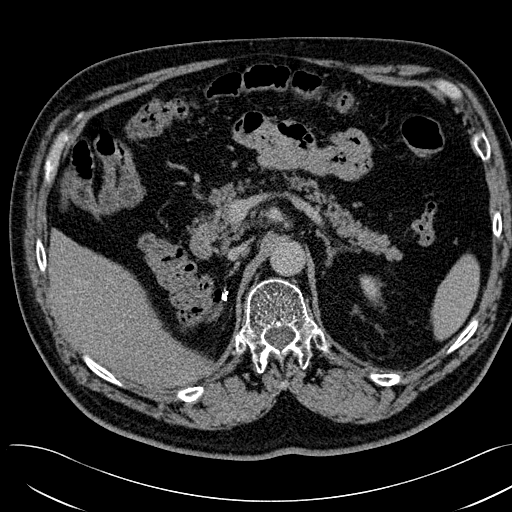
Picture 1: Delayed-phase CT, axial slice, soft-tissue window (W 350, L 50).
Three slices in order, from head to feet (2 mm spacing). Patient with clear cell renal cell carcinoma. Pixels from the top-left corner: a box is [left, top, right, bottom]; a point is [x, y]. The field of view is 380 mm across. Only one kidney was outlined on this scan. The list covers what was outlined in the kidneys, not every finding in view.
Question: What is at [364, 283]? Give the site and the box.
Answer: Left kidney, 23 × 14 mm; box [360, 275, 380, 303].
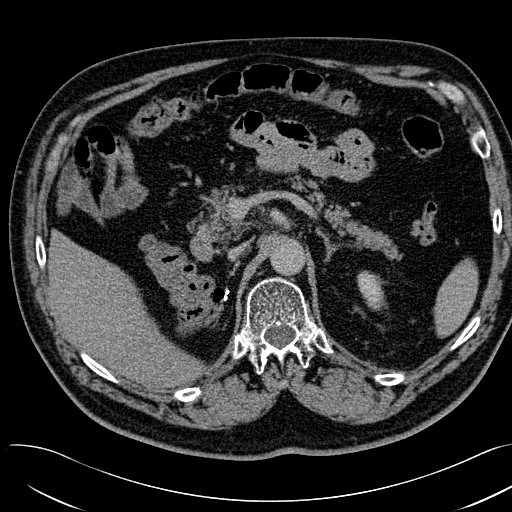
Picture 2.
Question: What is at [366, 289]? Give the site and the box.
Answer: Left kidney, 32 × 18 mm; box [357, 271, 385, 310].
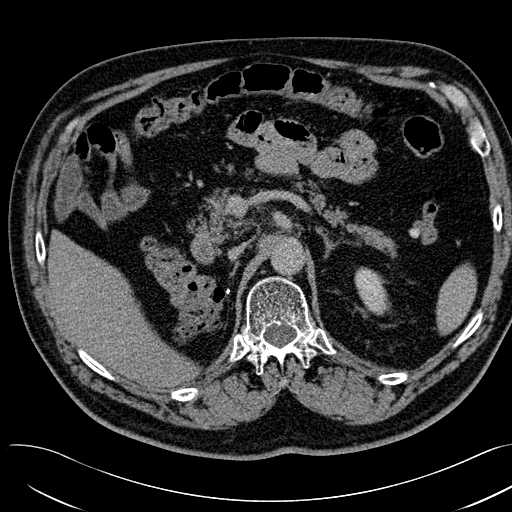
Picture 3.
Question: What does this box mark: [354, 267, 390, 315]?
Answer: Left kidney, 40 × 21 mm.